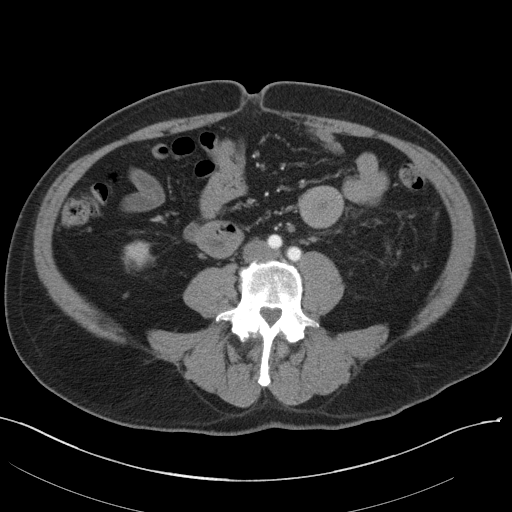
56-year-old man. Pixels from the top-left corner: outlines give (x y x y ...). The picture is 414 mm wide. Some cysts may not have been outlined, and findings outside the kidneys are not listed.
- Right kidney: 25 mm in long axis; outline (135 241 142 241 148 244 150 260 138 268 127 265 123 259 125 246)
Contrast-enhanced CT, axial slice, soft-tissue window.